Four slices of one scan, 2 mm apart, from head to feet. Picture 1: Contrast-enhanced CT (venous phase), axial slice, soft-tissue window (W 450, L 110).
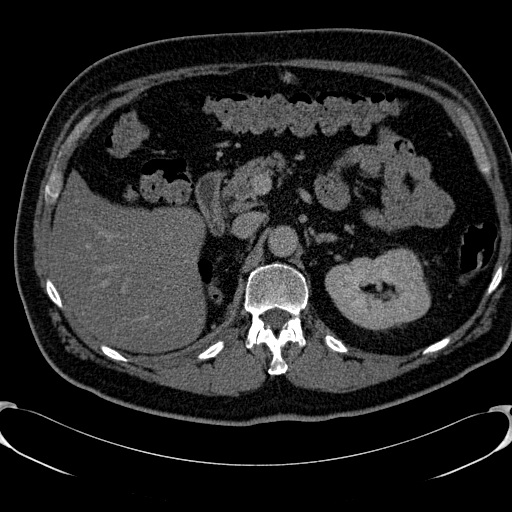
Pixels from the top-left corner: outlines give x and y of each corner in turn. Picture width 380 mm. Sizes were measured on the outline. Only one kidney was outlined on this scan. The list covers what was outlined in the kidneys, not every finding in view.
FINDINGS: Left kidney: 81 × 62 mm; <outline>397 248 413 251 420 262 430 302 427 311 413 320 385 329 361 326 341 313 325 288 326 274 336 265 361 257 374 259</outline>.
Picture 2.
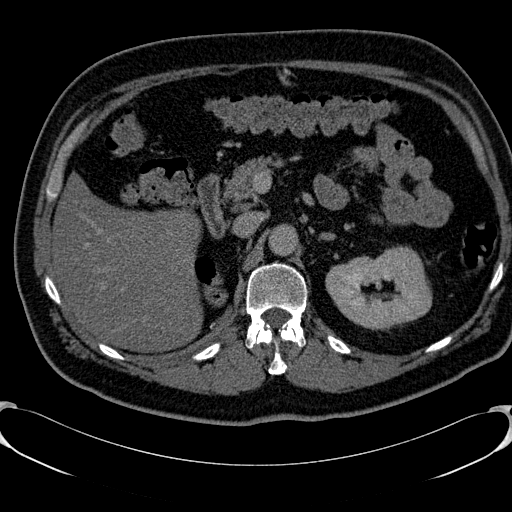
FINDINGS: The picture shows the left kidney, 82 mm in long axis; <outline>398 246 410 248 422 263 432 294 432 303 424 315 386 329 373 329 355 323 335 305 325 287 325 277 331 267 363 256 375 259 384 251</outline>.
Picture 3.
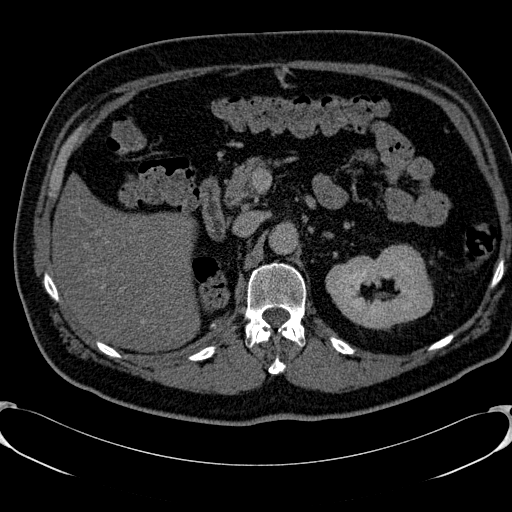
FINDINGS: Left kidney: 83 × 64 mm; <outline>393 245 410 246 423 260 433 288 433 304 423 315 386 329 372 328 351 320 333 302 325 286 326 275 332 266 357 256 376 259 384 249</outline>.
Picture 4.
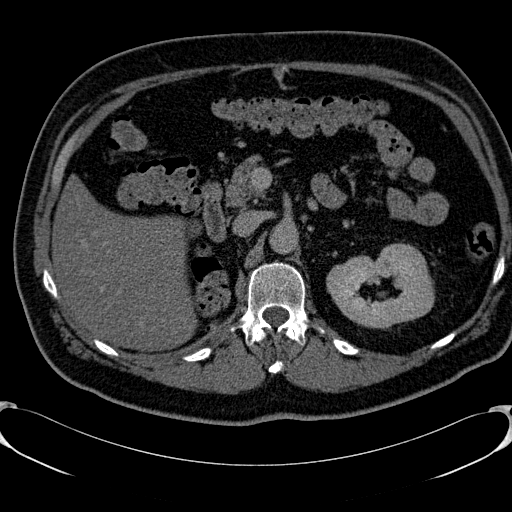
FINDINGS: The left kidney is seen (83 × 65 mm); <outline>402 243 415 247 426 263 435 292 433 306 421 316 387 328 365 326 345 316 326 289 326 276 335 265 362 255 375 261 382 248 391 244</outline>.